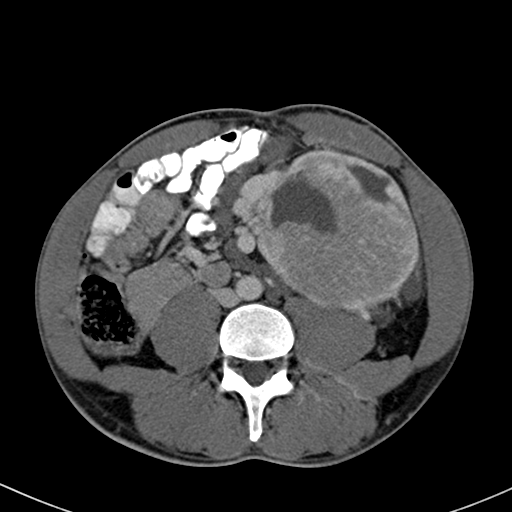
Axial slice of a contrast-enhanced CT, soft-tissue window.
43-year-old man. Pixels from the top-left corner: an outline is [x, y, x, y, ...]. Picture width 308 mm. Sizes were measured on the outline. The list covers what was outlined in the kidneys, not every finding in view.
The left kidney (part 1 of 3) is seen; outline [259, 248, 268, 254, 271, 259, 271, 263, 267, 262]. Left kidney (part 2 of 3): outline [328, 151, 357, 158, 387, 174, 376, 175, 359, 164, 346, 162, 328, 170, 322, 163, 303, 163, 296, 172, 288, 172, 295, 159, 303, 154]. The left kidney (part 3 of 3) is seen; outline [392, 179, 395, 187, 402, 193, 407, 203, 407, 207, 405, 207, 402, 204, 393, 201, 386, 202, 376, 201, 371, 193, 383, 193, 385, 188, 389, 186]. The region outlined for the mass in the left kidney (part 1 of 2) is seen; outline [342, 163, 359, 164, 370, 172, 363, 183, 375, 201, 397, 202, 408, 208, 417, 232, 417, 262, 399, 293, 382, 302, 353, 309, 319, 306, 284, 283, 270, 264, 271, 259, 259, 248, 254, 225, 257, 202, 271, 190, 280, 174, 296, 172, 303, 164, 322, 164, 328, 171]. The region outlined for the mass in the left kidney (part 2 of 2) is seen; outline [374, 174, 377, 176, 388, 176, 390, 178, 389, 185, 383, 192, 375, 190, 371, 186, 370, 179, 373, 177].